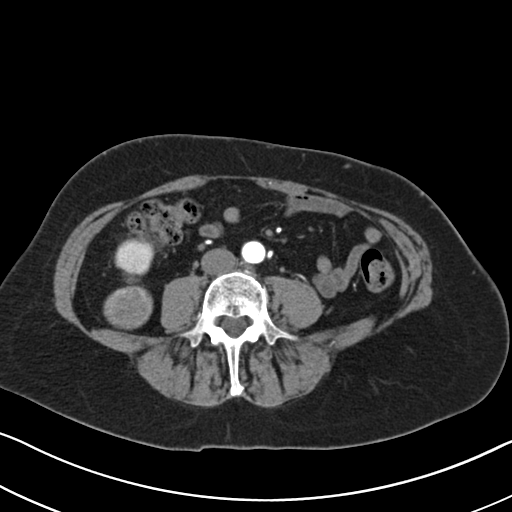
Arterial-phase CT, axial slice, soft-tissue window (W 400, L 40).
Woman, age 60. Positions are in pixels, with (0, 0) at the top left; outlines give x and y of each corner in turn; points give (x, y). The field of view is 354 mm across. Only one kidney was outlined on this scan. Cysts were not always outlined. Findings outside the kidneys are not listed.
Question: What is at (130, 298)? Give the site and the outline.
Answer: Right renal mass, 3.5 cm in long axis, about 50 HU; <outline>137 285 144 287 151 296 152 308 148 319 136 328 115 327 107 320 103 312 106 298 118 288</outline>.
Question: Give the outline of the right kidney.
Answer: <outline>130 238 137 238 150 242 153 246 154 253 149 270 140 276 130 279 122 270 115 266 114 256 116 249 121 242</outline>, 3.0 cm in long axis, about 130 HU.
Tissue diagnosis of the right renal mass: chromophobe renal cell carcinoma.